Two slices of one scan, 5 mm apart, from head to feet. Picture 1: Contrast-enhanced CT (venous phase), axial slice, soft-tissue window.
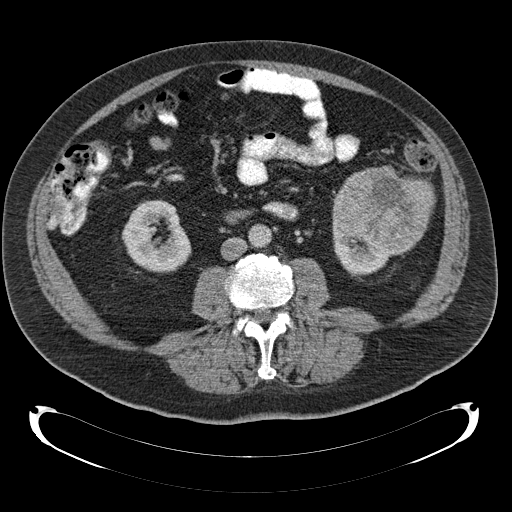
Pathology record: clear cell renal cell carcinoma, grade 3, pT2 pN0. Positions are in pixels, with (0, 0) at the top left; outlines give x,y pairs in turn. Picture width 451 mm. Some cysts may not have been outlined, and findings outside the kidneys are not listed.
Right kidney: 6.7 × 5.5 cm; outline (160,200,174,205,189,240,191,253,174,271,149,271,135,264,127,252,122,238,124,226,131,212,145,201). Left kidney: outline (332,227,343,236,354,238,379,254,388,256,385,266,368,274,353,275,347,272,336,257). The picture shows a left renal mass, 9.5 cm in long axis; outline (391,165,399,178,410,175,426,179,432,184,436,199,426,230,411,249,402,254,390,256,379,253,354,237,343,236,333,226,333,199,349,175,367,168).
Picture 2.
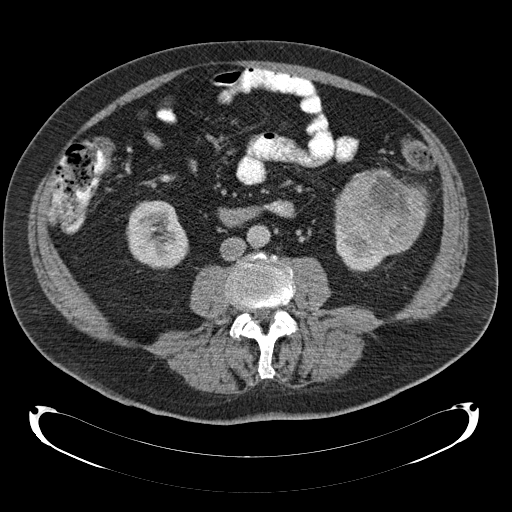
Right kidney: 6.4 × 5.1 cm; outline (157,200,174,208,186,234,188,250,186,256,172,267,153,268,135,259,129,250,126,234,129,215,141,202). The left kidney is seen; outline (335,226,347,237,361,241,370,249,386,257,368,271,349,269,336,252). Left renal mass: 8.7 × 7.8 cm; outline (366,170,389,170,405,183,416,183,425,187,428,211,421,232,408,249,397,254,384,255,370,249,361,241,347,237,335,225,335,200,353,175).